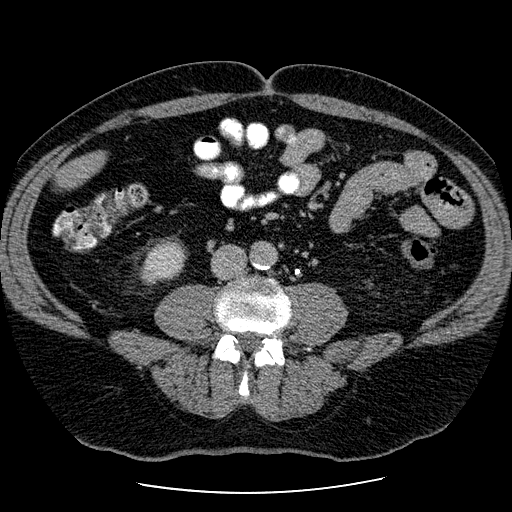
Axial slice of a delayed-phase CT, soft-tissue window (W 360, L 60).
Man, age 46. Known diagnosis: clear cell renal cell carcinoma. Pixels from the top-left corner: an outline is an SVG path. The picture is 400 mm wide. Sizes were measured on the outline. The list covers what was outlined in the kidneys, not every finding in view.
The right kidney is seen (42 mm in long axis, averaging 110 HU); outline M162 241H174L180 243L186 256L180 274L169 279L157 281L156 283L151 285L144 284L139 276V270L147 252L157 243Z.